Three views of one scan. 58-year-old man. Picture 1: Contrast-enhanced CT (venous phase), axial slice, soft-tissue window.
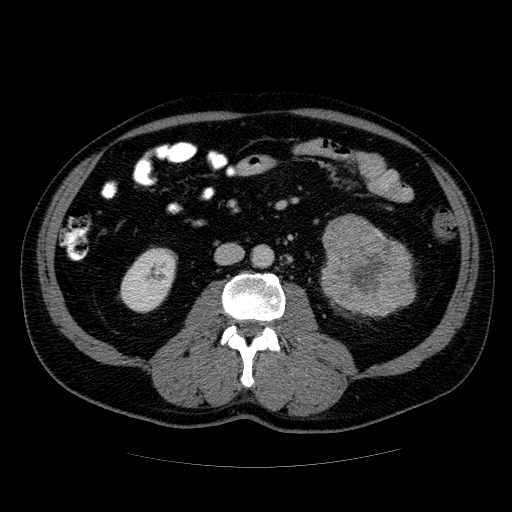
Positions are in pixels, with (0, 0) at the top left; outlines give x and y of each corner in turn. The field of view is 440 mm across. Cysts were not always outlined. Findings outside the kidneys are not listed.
[{"finding": "right kidney", "details": "6.2 cm in long axis", "outline": "<outline>162 248 172 251 176 258 174 277 161 304 145 312 128 308 120 297 120 285 128 268 150 249</outline>"}, {"finding": "left renal mass", "details": "10.0 cm in long axis", "outline": "<outline>347 214 362 216 387 237 404 244 413 259 412 274 415 295 413 302 385 316 365 316 340 308 326 297 319 280 321 268 326 261 322 238 328 221</outline>"}]
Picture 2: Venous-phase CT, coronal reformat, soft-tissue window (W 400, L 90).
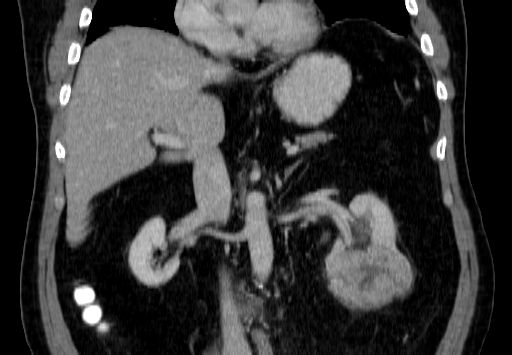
[{"finding": "right kidney", "details": "6.3 × 4.5 cm", "outline": "<outline>157 215 164 221 167 234 172 230 175 237 169 242 166 249 155 251 154 258 158 264 163 265 176 253 179 263 171 278 157 287 150 287 135 278 127 260 129 245 147 219</outline>"}, {"finding": "left kidney", "details": "6.3 × 5.5 cm", "outline": "<outline>361 192 375 192 381 200 386 201 392 212 397 231 396 246 374 243 368 233 356 226 351 233 351 243 339 243 332 249 339 233 334 219 340 204 347 205</outline>"}, {"finding": "left renal mass", "details": "7.9 × 6.7 cm", "outline": "<outline>356 227 368 233 374 243 386 244 394 247 408 258 414 275 410 290 406 296 395 296 392 301 381 307 352 310 339 302 327 287 328 282 323 274 326 254 339 244 351 243 352 233</outline>"}]
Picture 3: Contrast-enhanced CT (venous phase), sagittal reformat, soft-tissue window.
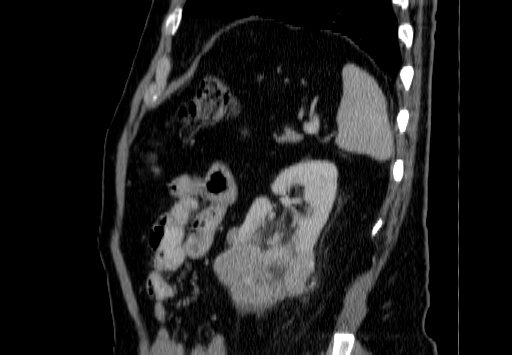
[{"finding": "left renal mass", "details": "8.8 cm in long axis", "outline": "<outline>230 227 240 228 239 240 242 244 250 240 257 230 266 227 271 234 268 244 293 242 312 251 314 270 305 293 299 296 286 297 263 313 241 313 237 310 227 288 219 281 213 268 214 259 228 249 227 234</outline>"}, {"finding": "left kidney", "details": "10.5 × 6.3 cm", "outline": "<outline>303 160 328 160 336 165 338 173 336 197 325 225 321 230 314 251 305 249 294 241 268 243 272 234 267 226 256 230 250 240 242 243 240 239 241 225 252 201 259 195 265 195 277 204 276 217 282 214 283 207 271 191 271 185 282 169</outline>"}]
In three dimensions the left renal mass is 10.0 × 7.7 cm across and 7.5 cm from top to bottom, with a volume near 230 mL. Pathologic stage pT2, which fits its size.
Pathology of the left renal mass: clear cell renal cell carcinoma.